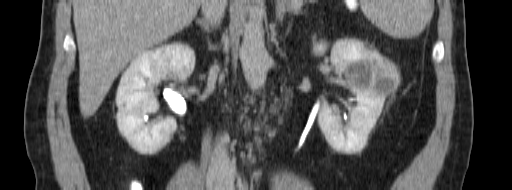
TECHNIQUE: Coronal reformat of a contrast-enhanced CT (delayed phase), soft-tissue window (W 400, L 50).
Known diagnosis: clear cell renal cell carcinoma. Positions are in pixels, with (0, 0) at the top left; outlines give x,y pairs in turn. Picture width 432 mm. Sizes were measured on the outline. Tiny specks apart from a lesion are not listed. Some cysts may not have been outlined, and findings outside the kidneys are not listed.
FINDINGS:
1. The picture shows the right kidney, 102 × 58 mm; outline (167,42,185,42,194,51,195,63,185,84,180,112,174,116,177,127,167,144,156,153,138,153,121,136,116,124,115,99,119,80,132,60,142,51).
2. The left kidney is seen; outline (314,39,323,39,331,44,337,39,359,39,366,49,374,48,379,51,378,55,353,59,344,70,345,79,354,88,385,99,367,144,360,153,338,153,332,150,317,124,316,102,319,95,325,92,329,103,338,104,337,95,345,98,350,94,342,86,326,81,317,67,323,57,312,52).
3. A left renal mass is seen (48 × 35 mm, mean 65 HU); outline (380,54,394,62,399,71,400,82,395,92,386,97,377,97,370,91,360,91,346,79,345,69,348,63,355,59,366,59).